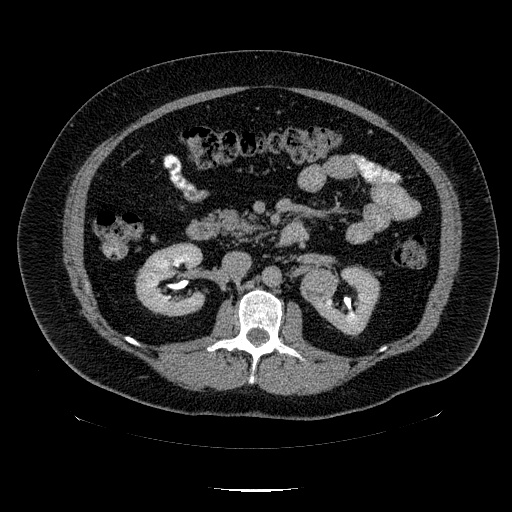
Picture 1: Axial slice of a contrast-enhanced CT, soft-tissue window.
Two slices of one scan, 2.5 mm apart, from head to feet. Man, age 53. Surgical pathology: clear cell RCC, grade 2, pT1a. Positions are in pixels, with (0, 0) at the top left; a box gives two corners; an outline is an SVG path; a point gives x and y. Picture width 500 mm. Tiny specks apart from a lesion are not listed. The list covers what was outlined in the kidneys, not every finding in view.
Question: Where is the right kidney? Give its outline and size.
Answer: Outline M190 243L199 247L202 258L198 266L203 272V277L190 280L183 289L176 292L169 288L165 293L183 296L188 290H197L204 295L200 309L179 316H169L152 312L143 305L136 294L135 281L138 270L155 251L173 244Z, 79 × 72 mm.
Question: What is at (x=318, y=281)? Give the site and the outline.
Answer: Left renal mass, 40 × 34 mm; outline M313 268H322L329 270L337 276L338 280L336 291L332 297L324 302L312 303L303 298L300 291V285L303 277Z.
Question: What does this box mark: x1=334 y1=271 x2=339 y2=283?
Answer: Left kidney (part 1 of 2).
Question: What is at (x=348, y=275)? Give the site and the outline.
Answer: Left kidney (part 2 of 2); outline M355 265L372 271L379 281V297L366 326L361 332L353 336L337 329L320 316L311 303H324L332 297L333 302L338 303L337 308L340 309L345 295L351 297L353 303L356 291L342 279L340 273L343 268Z.
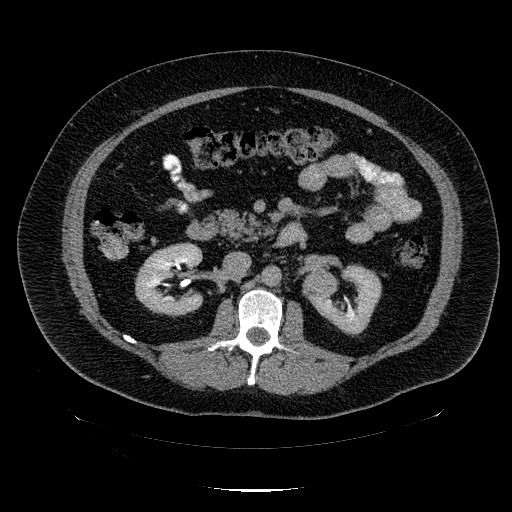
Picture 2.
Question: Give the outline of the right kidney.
Answer: Outline M189 243L196 245L201 251L202 258L194 268L202 272V278L193 280L182 288L179 286L180 279L176 274L163 280L172 284L167 292L173 297L180 296L191 288L200 292L203 298L200 307L192 312L177 316L148 309L135 293V278L145 260L154 251L172 244Z, 79 × 70 mm.
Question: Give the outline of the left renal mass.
Answer: Outline M313 270H326L336 278V290L326 299L312 302L303 295V280Z, 37 × 31 mm.
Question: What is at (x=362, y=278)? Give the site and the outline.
Answer: Left kidney; outline M350 264H359L372 270L381 285L379 300L367 326L355 335L343 332L321 316L310 302H321L329 298L333 301H342L344 294L354 304V297L357 292L353 285L340 275L338 266L340 265L344 268Z.